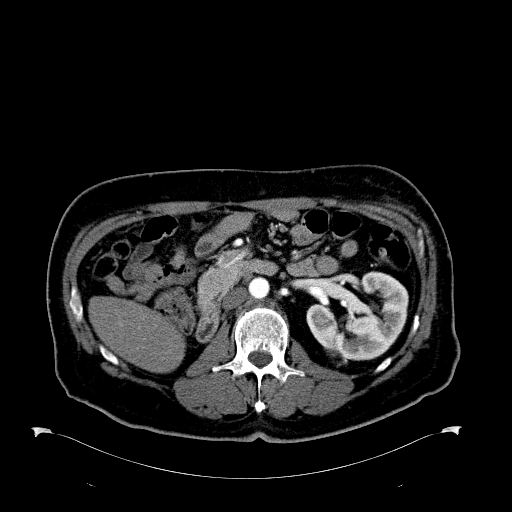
Picture 1: Axial slice of a contrast-enhanced CT (arterial phase), soft-tissue window (W 300, L 70).
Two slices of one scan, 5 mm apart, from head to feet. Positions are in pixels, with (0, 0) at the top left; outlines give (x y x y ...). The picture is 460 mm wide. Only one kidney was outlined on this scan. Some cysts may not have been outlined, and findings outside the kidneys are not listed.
- Region outlined as a mass in the upper pole of the left kidney: outline (326 349 336 350 341 355 331 356 327 354)
- Left kidney: 95 mm in long axis; outline (372 271 391 276 406 289 408 299 406 319 401 331 386 351 371 359 353 360 343 357 336 350 325 348 316 341 306 321 306 311 309 306 328 299 338 321 347 310 337 298 345 291 350 291 366 304 371 301 380 309 380 298 366 294 354 286 364 274)
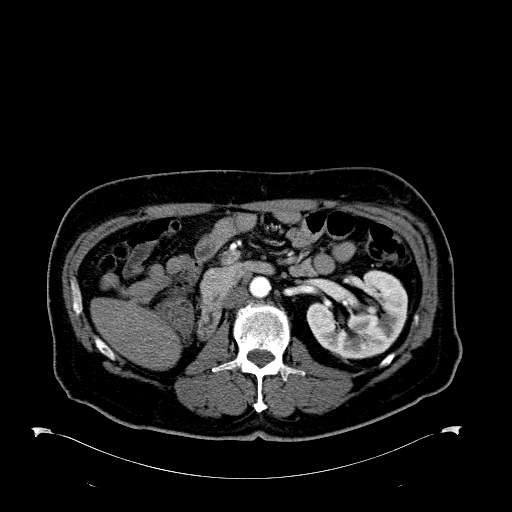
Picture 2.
- Left kidney: 94 × 71 mm; outline (368 271 383 271 394 276 406 291 406 318 395 341 386 351 372 356 348 358 321 346 306 320 306 311 311 303 330 300 335 320 339 316 343 318 338 326 351 334 347 325 348 312 337 300 348 292 364 306 368 304 366 298 376 303 376 315 380 316 384 311 381 305 357 286)